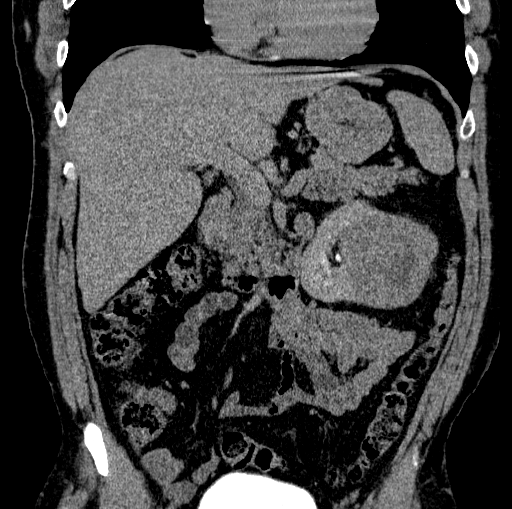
Contrast-enhanced CT (delayed phase), coronal reformat, soft-tissue window.
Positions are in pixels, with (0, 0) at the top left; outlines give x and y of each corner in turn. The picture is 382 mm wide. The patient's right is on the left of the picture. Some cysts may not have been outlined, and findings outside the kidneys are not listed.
[{"finding": "left kidney", "outline": "<outline>354 200 366 203 369 207 342 228 338 240 347 300 328 302 313 297 301 282 301 259 326 214</outline>"}, {"finding": "left renal mass", "details": "8.2 × 7.5 cm", "outline": "<outline>366 208 375 208 384 213 414 219 417 223 427 225 436 237 437 251 431 263 429 277 419 296 407 305 390 309 379 308 348 300 343 259 339 248 340 234 343 227</outline>"}]
Tissue diagnosis of the left renal mass: renal cell carcinoma of the clear cell type.